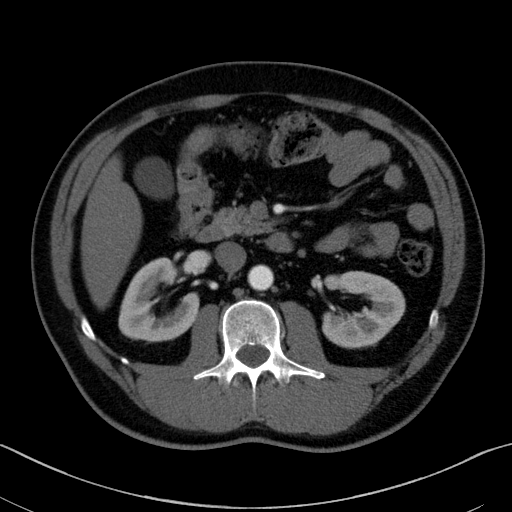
Picture 1: Contrast-enhanced CT, axial slice, soft-tissue window (W 450, L 110).
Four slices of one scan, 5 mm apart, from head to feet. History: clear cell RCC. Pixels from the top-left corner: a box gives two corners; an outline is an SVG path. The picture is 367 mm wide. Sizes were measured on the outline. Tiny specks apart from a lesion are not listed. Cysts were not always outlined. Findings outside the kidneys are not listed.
FINDINGS:
1. The right kidney is seen (65 × 55 mm); outline M164 256L170 258L182 268L186 278L181 283L163 289L161 285L158 286V292L164 295L177 289L156 303L155 314L158 317L172 310L182 295L196 292L199 298V307L194 321L187 331L169 340L150 342L132 339L121 334L118 325L120 305L131 279L141 266L153 259Z.
2. The picture shows the left kidney, 64 mm in long axis, averaging 120 HU; outline M347 271H363L382 276L402 291L405 301L404 312L398 323L374 344L359 347L338 345L322 331V315L329 309L326 301L349 313L359 312L364 306L370 307L371 302L361 294L326 288L327 277Z.
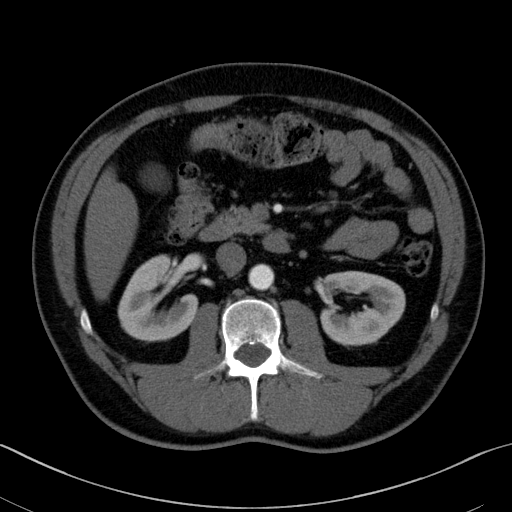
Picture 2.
FINDINGS:
1. Right kidney: 65 × 54 mm, mean 120 HU; outline M165 254L175 258L188 278L181 286L174 288L164 296L155 310L167 309L178 298L188 293L196 295L197 310L187 329L170 339H136L124 332L117 313L119 301L135 269L150 258Z.
2. Left kidney: 64 × 56 mm, mean 115 HU; outline M344 271H361L393 281L402 288L405 297L404 310L400 318L375 342L345 345L335 342L324 333L320 320L325 305L320 295L326 275Z.
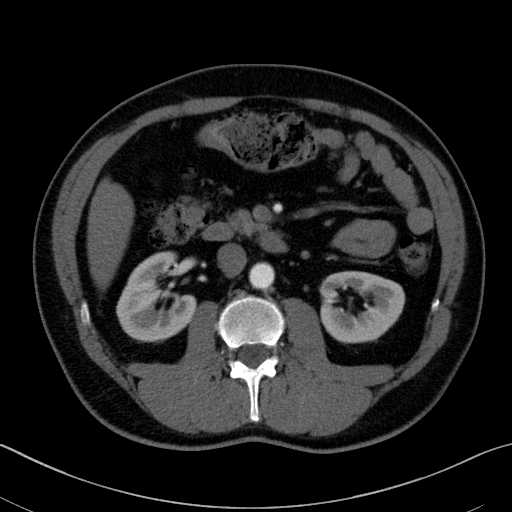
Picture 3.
FINDINGS:
1. The right kidney (part 1 of 2) is seen (69 × 54 mm, averaging 120 HU); outline M173 251L177 254L184 272L177 277L172 290L194 295L196 300L195 311L184 329L171 337L153 342L134 339L121 328L116 314L117 301L138 264L157 252Z.
2. Right kidney (part 2 of 2): 7 × 4 mm; box x1=181 y1=277 x2=188 y2=284.
3. The picture shows the left kidney, 64 × 53 mm, mean 115 HU; outline M342 271H361L397 282L405 298L402 311L396 321L374 340L352 343L339 341L326 331L320 317L319 289L325 276Z.
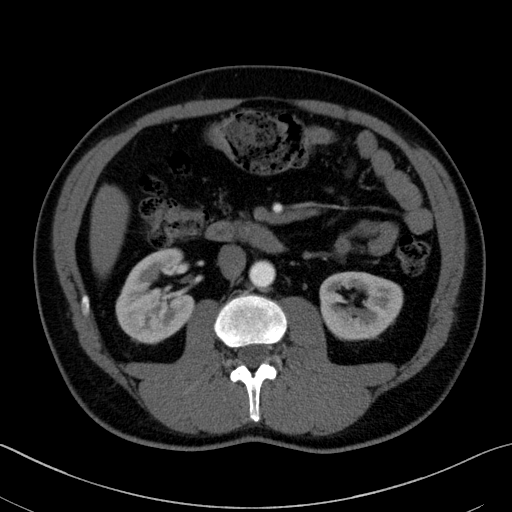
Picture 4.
FINDINGS:
1. A mass in the right kidney is seen (30 × 25 mm, about 125 HU); outline M136 304H139L140 305L143 307H152L161 317L160 330L157 333L153 341L146 342L135 339L132 333L127 328L126 322L124 320L125 319L126 316L130 309Z.
2. The right kidney is seen (averaging 120 HU); outline M177 248L183 253L185 273L169 276L160 274L151 287L163 288L170 284L172 290L186 286L180 279L188 276L190 287L187 293L194 299V308L181 328L171 336L156 343L138 342L121 329L115 312L116 299L130 270L142 257L160 249Z.
3. The picture shows the left kidney, 61 × 50 mm, averaging 115 HU; outline M346 271L364 272L382 277L400 287L403 295L402 306L393 322L376 337L356 340L341 339L327 328L320 311L319 289L324 278Z.